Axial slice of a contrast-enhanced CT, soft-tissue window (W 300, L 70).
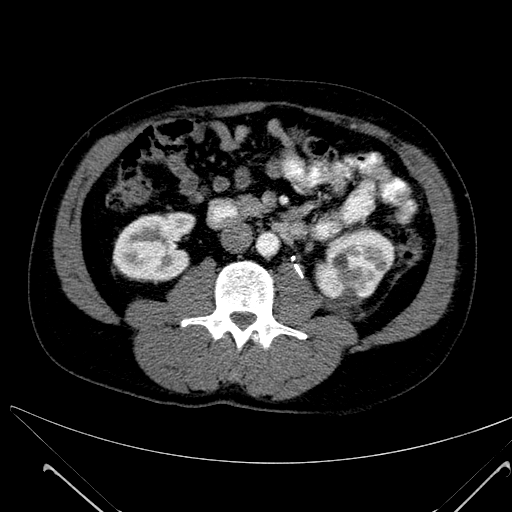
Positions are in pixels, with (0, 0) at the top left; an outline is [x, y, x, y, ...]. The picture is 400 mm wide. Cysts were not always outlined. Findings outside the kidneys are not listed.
[{"finding": "right kidney", "details": "74 mm in long axis", "outline": "[180, 211, 195, 217, 195, 224, 187, 239, 178, 243, 189, 258, 188, 266, 180, 275, 158, 282, 142, 281, 121, 274, 113, 264, 112, 253, 119, 233, 139, 216]"}, {"finding": "left renal cyst (no. 1)", "details": "15 × 14 mm", "outline": "[338, 253, 345, 253, 347, 256, 348, 266, 346, 269, 339, 270, 334, 268, 332, 264, 333, 258]"}, {"finding": "left renal cyst (no. 2)", "details": "24 × 17 mm", "outline": "[348, 287, 353, 288, 361, 300, 358, 307, 349, 307, 345, 313, 332, 310, 334, 300, 340, 296, 344, 289]"}, {"finding": "left kidney", "details": "68 mm in long axis", "outline": "[369, 228, 392, 242, 395, 255, 393, 263, 370, 296, 361, 299, 354, 288, 348, 286, 339, 296, 331, 299, 316, 285, 315, 266, 324, 260, 327, 245, 335, 238]"}]